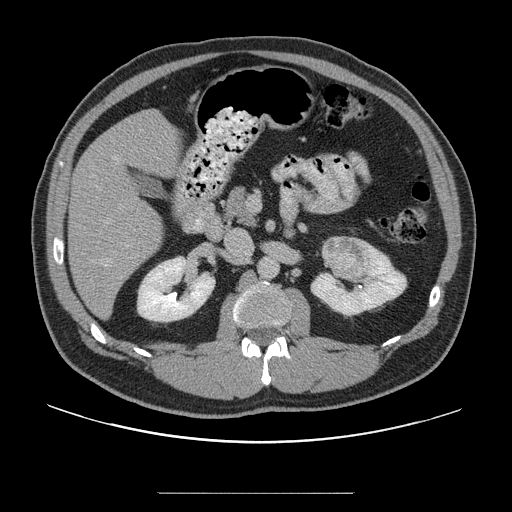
Picture 1: Contrast-enhanced CT, axial slice, soft-tissue window (W 400, L 40).
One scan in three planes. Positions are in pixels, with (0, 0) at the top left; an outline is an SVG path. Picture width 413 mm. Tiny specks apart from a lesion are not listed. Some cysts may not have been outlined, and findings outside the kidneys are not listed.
The right kidney is seen (6.9 cm in long axis); outline M182 256L197 263L198 272L213 273L215 285L210 296L190 316L168 323H158L140 316L137 311L138 290L141 281L147 272L164 260Z. The picture shows a tumor in the left kidney, 4.4 × 3.5 cm, averaging 100 HU; outline M334 236H348L367 242L372 253L370 271L363 278L352 281L335 275L325 267L322 257V246L325 240Z. Left kidney: averaging 140 HU; outline M371 245L390 258L394 268L403 273L406 280V286L399 296L371 311L350 316L333 311L311 291L312 281L320 272H332L341 278L340 280L346 288H352L350 281L363 278L372 268Z.
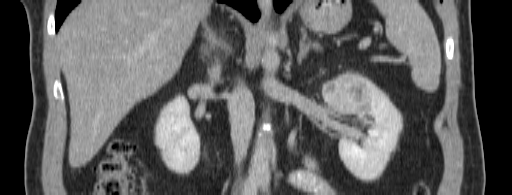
Picture 2: Coronal reformat of a contrast-enhanced CT, soft-tissue window (W 400, L 40).
Right kidney: 6.3 × 3.7 cm, averaging 150 HU; outline M177 96H184L190 106V117L199 137L200 154L197 164L189 172H174L168 169L154 140V127L161 109Z. A tumor in the left kidney is seen (4.5 × 3.8 cm, about 105 HU); outline M340 74H353L363 78L372 90L371 110L341 117L328 113L322 95L323 84Z. The picture shows the left kidney, outline M359 74L389 96L403 119V129L395 150L381 175L368 182L352 175L338 153V140L344 127L355 115L372 110V87L363 77L357 76Z.
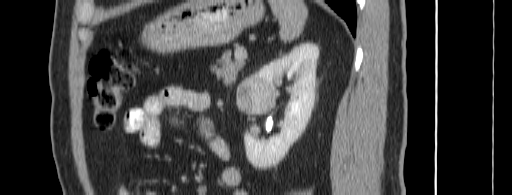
Picture 3: Sagittal reformat of a contrast-enhanced CT, soft-tissue window (W 400, L 40).
Tumor in the left kidney: 3.7 cm in long axis, mean 95 HU; outline M251 74H257L260 77L270 78L274 86L279 91V94L275 100V107L269 113L255 114L251 119L248 115L243 113L237 107L236 90L238 84L244 78Z. Left kidney: averaging 150 HU; outline M309 40L319 48L315 103L310 120L283 160L269 169H258L246 157L244 134L256 124L259 127V135L266 138L271 133L265 132L263 124L265 117L273 109L274 125L271 131L278 132L276 124L284 114L289 98L285 87L292 82L283 77L281 85L277 88L270 78L260 76L256 72L263 65Z.
In three dimensions the tumor in the left kidney is 4.4 × 3.5 × 3.8 cm (long axis, short axis, height), with a volume near 28 mL.
Pathology of the tumor in the left kidney: renal cell carcinoma of the clear cell type.